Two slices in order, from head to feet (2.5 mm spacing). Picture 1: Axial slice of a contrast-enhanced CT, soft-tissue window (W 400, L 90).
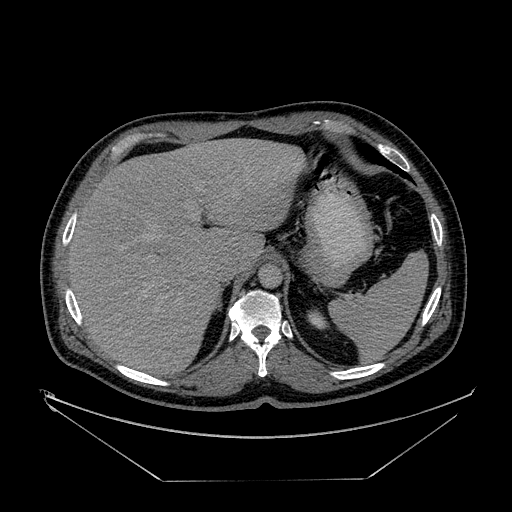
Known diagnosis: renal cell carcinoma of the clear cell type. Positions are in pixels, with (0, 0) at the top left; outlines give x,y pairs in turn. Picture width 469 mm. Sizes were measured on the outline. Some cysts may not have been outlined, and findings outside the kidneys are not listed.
Left kidney: 24 × 14 mm, about 95 HU; outline (315,309,318,310,327,321,328,326,320,329,310,324,307,318,307,311).
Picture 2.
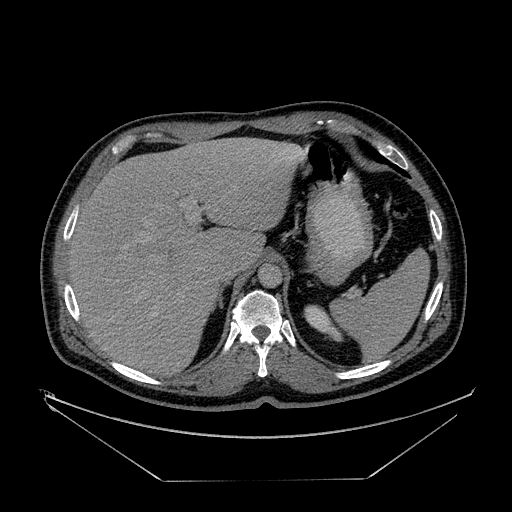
The left kidney is seen (mean 120 HU); outline (315,304,323,307,333,323,341,331,344,341,334,341,311,327,303,315,305,305).